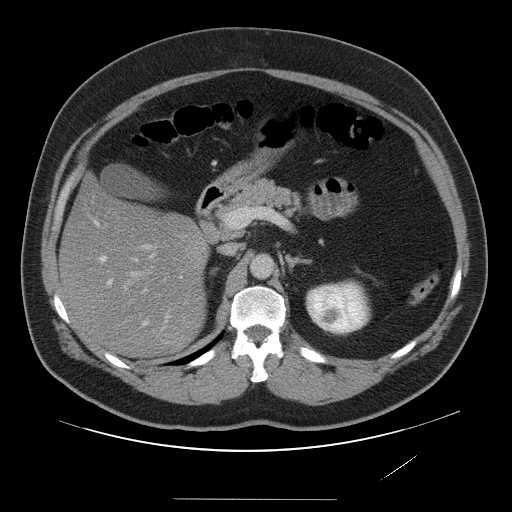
Axial slice of a contrast-enhanced CT, soft-tissue window (W 400, L 40).
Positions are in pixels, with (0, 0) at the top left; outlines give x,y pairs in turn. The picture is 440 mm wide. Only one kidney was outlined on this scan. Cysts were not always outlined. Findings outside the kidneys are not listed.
Left renal mass: 1.5 × 1.2 cm, mean 50 HU; outline (328,309,334,309,337,312,337,318,330,324,326,323,322,319,324,312). The left kidney is seen (6.0 × 5.0 cm); outline (353,279,365,290,371,316,366,325,352,332,327,332,312,321,306,309,306,292,316,285).